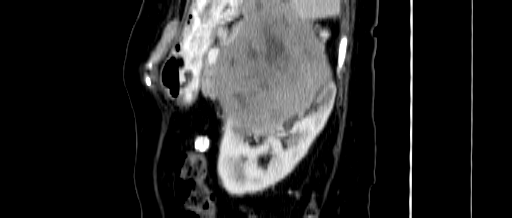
Contrast-enhanced CT, sagittal reformat, soft-tissue window (W 300, L 70).
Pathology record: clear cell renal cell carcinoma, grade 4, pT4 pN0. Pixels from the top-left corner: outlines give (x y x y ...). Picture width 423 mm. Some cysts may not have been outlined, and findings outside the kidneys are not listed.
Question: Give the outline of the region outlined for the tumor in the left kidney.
Answer: Outline (260 6 283 6 311 22 315 27 318 38 324 43 335 86 320 94 309 108 273 132 237 132 225 129 221 116 222 110 212 91 215 89 226 91 230 88 242 88 248 83 252 74 244 49 230 47 226 40 231 27).
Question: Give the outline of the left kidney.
Answer: Outline (330 88 336 88 326 123 290 174 256 193 239 196 222 187 217 172 217 161 223 128 237 133 273 133 310 108 321 94).